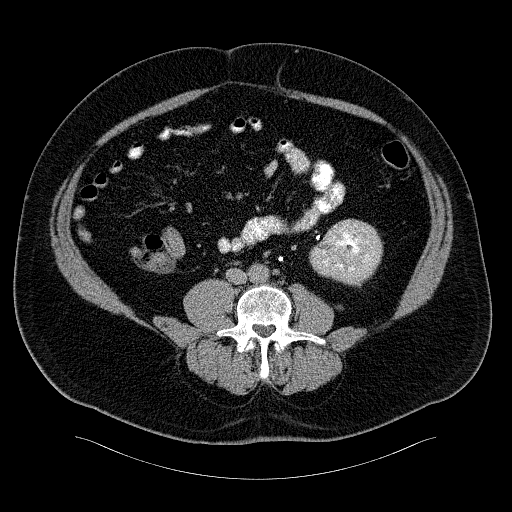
Picture 1: Axial slice of a contrast-enhanced CT, soft-tissue window (W 350, L 50).
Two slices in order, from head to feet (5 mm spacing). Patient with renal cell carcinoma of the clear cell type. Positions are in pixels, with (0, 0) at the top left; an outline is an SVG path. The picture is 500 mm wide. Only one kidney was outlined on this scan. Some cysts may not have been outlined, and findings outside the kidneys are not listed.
The picture shows the left kidney, 74 mm in long axis, averaging 115 HU; outline M347 219L373 226L382 242V255L372 276L359 286L323 276L313 269L310 263V250L319 243L333 224Z.
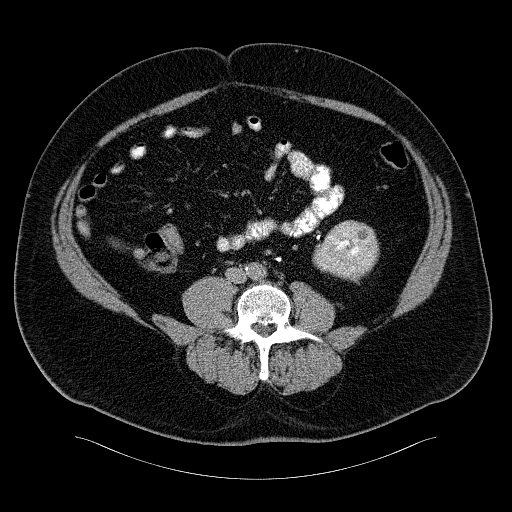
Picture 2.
Left kidney: 52 mm in long axis, about 120 HU; outline M354 226L369 237L372 253L365 266L354 270H341L323 262L321 255L327 237L336 228Z.